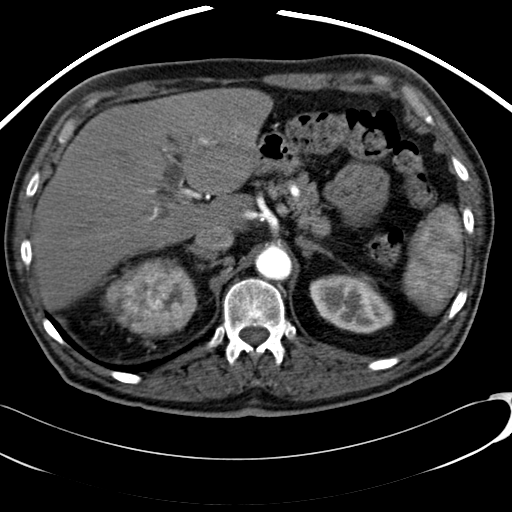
Picture 1: Axial slice of a contrast-enhanced CT (arterial phase), soft-tissue window.
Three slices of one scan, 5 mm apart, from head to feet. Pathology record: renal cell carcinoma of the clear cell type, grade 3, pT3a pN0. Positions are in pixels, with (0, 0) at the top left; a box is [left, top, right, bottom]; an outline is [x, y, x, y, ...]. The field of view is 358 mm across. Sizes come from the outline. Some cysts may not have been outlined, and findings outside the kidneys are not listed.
FINDINGS:
1. Mass in the right kidney: 67 × 56 mm; outline [152, 257, 176, 258, 192, 279, 196, 297, 196, 309, 182, 329, 165, 336, 144, 337, 120, 326, 104, 310, 101, 302, 106, 286, 121, 276, 125, 268].
2. The picture shows the left kidney, 64 mm in long axis; outline [335, 273, 367, 276, 392, 307, 394, 320, 371, 333, 356, 333, 340, 328, 323, 319, 317, 311, 310, 296, 310, 284, 316, 279].
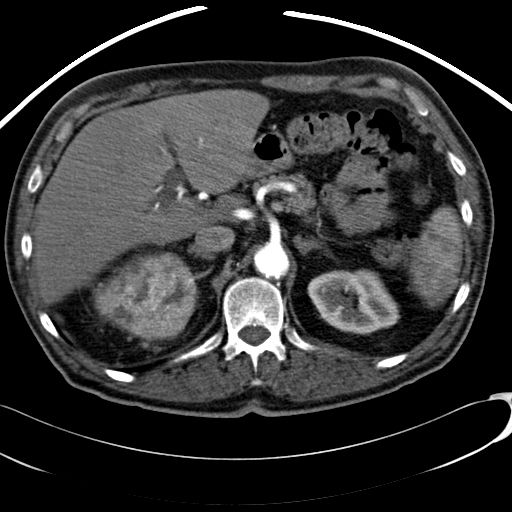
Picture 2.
FINDINGS:
1. Mass in the right kidney: 74 × 62 mm; outline [172, 252, 189, 266, 197, 291, 195, 308, 177, 337, 150, 341, 100, 319, 92, 297, 95, 284, 113, 275, 115, 268, 135, 254].
2. Left kidney: 68 mm in long axis; outline [334, 270, 373, 271, 396, 302, 398, 319, 394, 324, 367, 334, 341, 330, 325, 322, 308, 293, 310, 280].
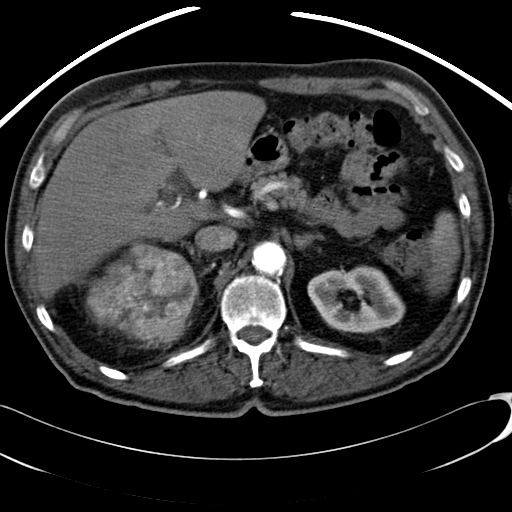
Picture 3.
FINDINGS:
1. Mass in the right kidney: 81 × 73 mm; outline [135, 242, 150, 243, 180, 254, 194, 272, 198, 286, 197, 298, 185, 333, 171, 343, 148, 344, 99, 326, 91, 320, 86, 308, 89, 280, 102, 276, 104, 266, 116, 260].
2. Left kidney (part 1 of 2): 5 × 2 mm; box [347, 297, 353, 300].
3. The picture shows the left kidney (part 2 of 2), 71 × 48 mm; outline [359, 266, 373, 267, 381, 270, 403, 302, 404, 312, 396, 324, 369, 333, 340, 330, 327, 325, 308, 295, 308, 283, 313, 277, 331, 269, 347, 271].